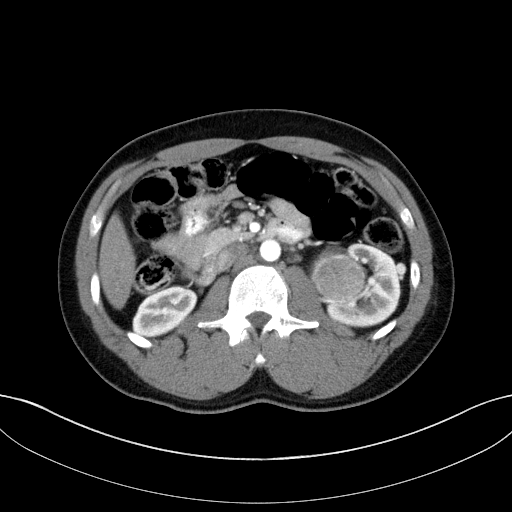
Picture 1: Arterial-phase CT, axial slice, soft-tissue window (W 350, L 50).
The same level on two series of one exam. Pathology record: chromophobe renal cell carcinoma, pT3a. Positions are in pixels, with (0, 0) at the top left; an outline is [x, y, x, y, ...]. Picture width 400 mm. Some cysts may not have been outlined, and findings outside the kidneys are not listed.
FINDINGS:
1. Right kidney: 56 × 32 mm; outline [173, 286, 181, 286, 195, 293, 194, 307, 172, 330, 156, 336, 147, 336, 133, 330, 133, 317, 145, 297].
2. Left renal mass: 48 × 40 mm, averaging 85 HU; outline [326, 248, 340, 249, 347, 253, 364, 271, 364, 282, 360, 293, 348, 305, 323, 300, 310, 277, 312, 263].
3. The left kidney is seen; outline [355, 243, 370, 245, 391, 255, 399, 279, 400, 293, 396, 309, 382, 322, 368, 326, 341, 323, 332, 319, 326, 311, 324, 301, 348, 305, 356, 299, 364, 286, 363, 269, 344, 251].
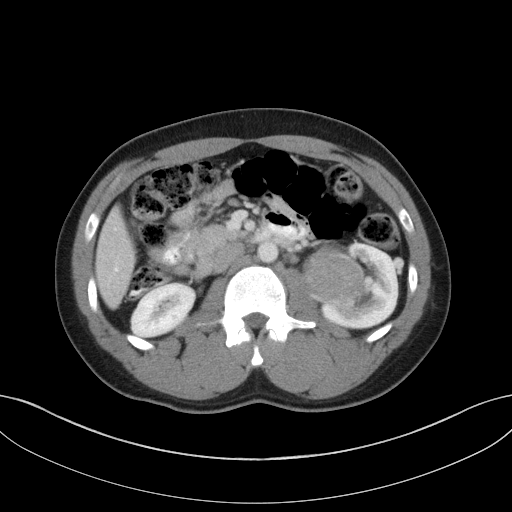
Picture 2: Contrast-enhanced CT (venous phase), axial slice, soft-tissue window (W 400, L 50).
FINDINGS:
1. The picture shows the right kidney, 58 × 35 mm, mean 180 HU; outline [171, 282, 180, 282, 194, 290, 195, 298, 192, 307, 174, 329, 152, 337, 144, 337, 132, 331, 131, 318, 138, 300, 153, 288].
2. The picture shows a left renal mass, 54 × 44 mm, mean 85 HU; outline [326, 244, 343, 249, 363, 272, 365, 291, 346, 310, 315, 299, 302, 272, 305, 258].
3. The left kidney is seen; outline [353, 242, 364, 243, 386, 252, 392, 258, 396, 270, 398, 294, 395, 309, 384, 322, 367, 328, 350, 328, 325, 319, 321, 309, 321, 302, 346, 311, 366, 291, 361, 267, 344, 250].
Mean attenuation of the left renal mass: 85 HU on picture 1 (arterial phase) and 85 HU on picture 2 (venous phase).